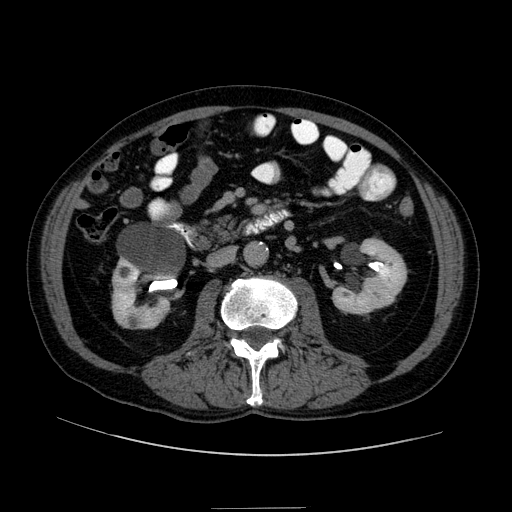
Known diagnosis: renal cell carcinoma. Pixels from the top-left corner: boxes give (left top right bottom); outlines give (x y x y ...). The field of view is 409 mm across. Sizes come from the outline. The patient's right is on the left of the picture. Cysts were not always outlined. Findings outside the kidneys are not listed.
[{"finding": "cyst in the middle part of the right kidney (no. 1) (part 1 of 2)", "details": "10 × 8 mm", "box": "(119 267 130 277)"}, {"finding": "cyst in the middle part of the right kidney (no. 1) (part 2 of 2)", "details": "57 mm in long axis", "outline": "(135 223 150 223 158 228 173 229 183 239 185 258 177 275 172 276 152 276 140 271 117 253 116 243 120 233 126 226)"}, {"finding": "cyst in the middle part of the right kidney (no. 2)", "details": "11 × 9 mm", "outline": "(131 315 137 317 139 321 134 328 131 328 128 322 128 317)"}, {"finding": "right kidney", "details": "65 × 58 mm", "outline": "(119 256 149 276 176 276 175 298 170 301 170 311 153 329 128 329 116 323 111 309 113 289 111 281)"}, {"finding": "left kidney (part 1 of 2)", "box": "(336 264 343 270)"}, {"finding": "left kidney (part 2 of 2)", "details": "68 mm in long axis", "outline": "(375 237 383 240 401 254 407 268 405 284 388 306 366 315 343 313 332 302 330 280 345 283 346 273 352 270 343 258 356 251 364 239)"}]
Axial slice of a contrast-enhanced CT, soft-tissue window.